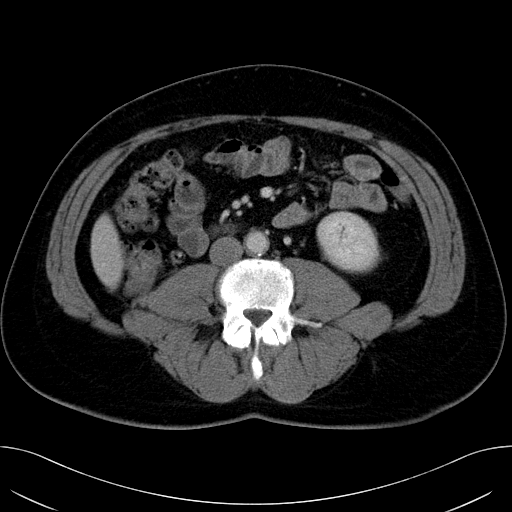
Picture 1: Axial slice of a contrast-enhanced CT (venous phase), soft-tissue window (W 400, L 90).
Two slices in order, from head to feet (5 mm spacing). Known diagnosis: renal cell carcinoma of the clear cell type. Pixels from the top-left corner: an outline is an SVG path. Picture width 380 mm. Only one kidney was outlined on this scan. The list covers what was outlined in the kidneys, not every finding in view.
[{"finding": "left kidney", "details": "54 × 42 mm", "outline": "M335 211H348L366 219L375 230L381 259L377 266L365 273H351L336 268L323 259L316 237V228L323 216Z"}]
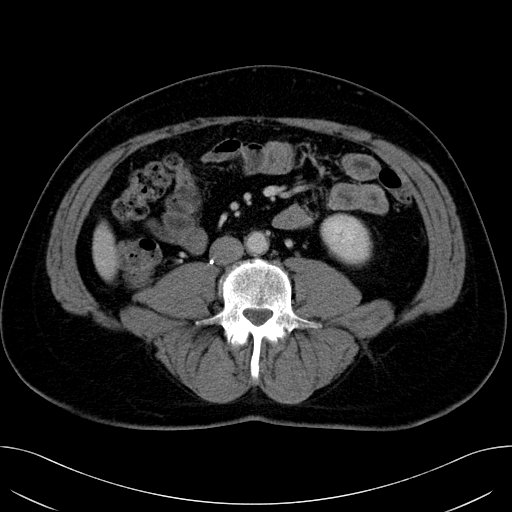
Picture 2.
[{"finding": "left kidney", "details": "46 × 35 mm", "outline": "M335 213H347L363 221L370 232L373 245L372 256L367 263L360 267L349 266L328 254L319 232L320 224L326 216Z"}]